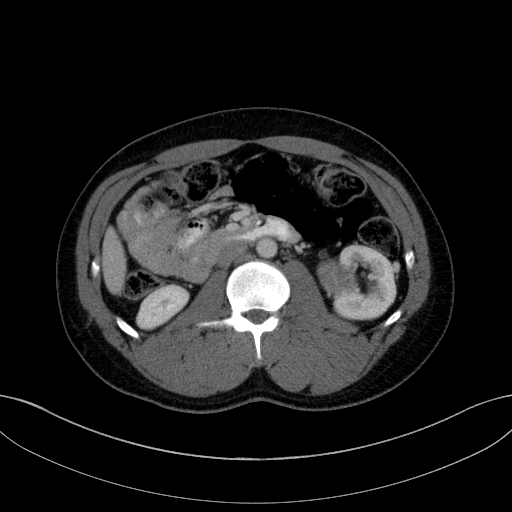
Picture 1: Axial slice of a contrast-enhanced CT (venous phase), soft-tissue window (W 450, L 110), mean of 3 thin slices.
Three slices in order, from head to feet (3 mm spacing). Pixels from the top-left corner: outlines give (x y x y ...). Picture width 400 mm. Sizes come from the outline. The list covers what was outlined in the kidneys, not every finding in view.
| Finding | Details | Position |
|---|---|---|
| Right kidney | 48 × 26 mm, about 190 HU | outline (170 284 179 285 188 291 189 296 187 303 169 320 152 329 143 329 137 325 135 318 140 304 152 292) |
| Edge of the mass in the left kidney | 35 × 28 mm | outline (329 258 337 260 349 267 356 276 357 280 354 290 340 296 329 297 321 285 317 275 318 264) |
| Left kidney | 62 × 52 mm, about 155 HU | outline (353 244 367 246 382 252 391 262 394 270 396 297 384 314 371 320 350 320 337 315 333 309 332 298 353 291 357 278 362 291 367 291 361 273 363 271 367 273 367 270 359 267 355 275 349 267 337 259 344 247) |
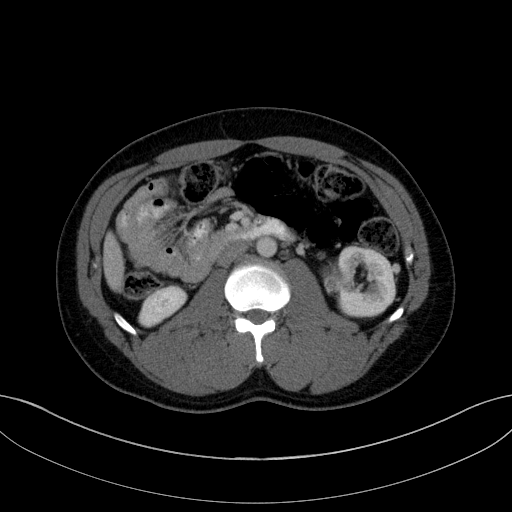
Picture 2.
| Finding | Details | Position |
|---|---|---|
| Right kidney | 44 × 23 mm, mean 190 HU | outline (170 285 175 285 179 286 185 292 186 298 180 309 161 322 149 327 143 326 138 323 138 316 143 301 157 289) |
| Edge of the mass in the left kidney | 25 mm in long axis | outline (331 263 335 263 350 282 346 289 341 290 334 294 330 294 325 290 322 271 324 266) |
| Left kidney | 59 × 50 mm | outline (348 246 370 248 385 255 391 264 396 283 395 299 376 316 350 317 342 314 337 306 334 294 347 289 350 282 335 262 340 252) |
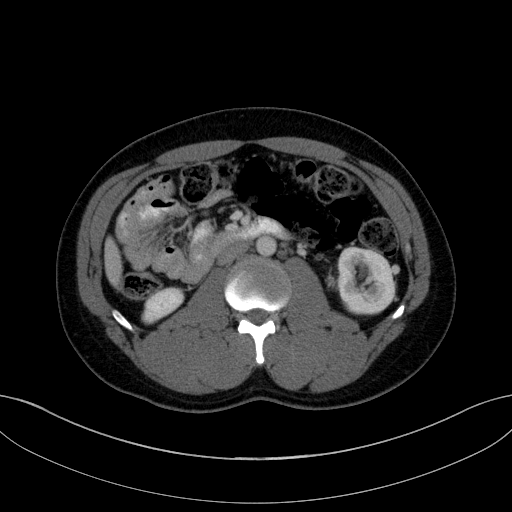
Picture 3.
| Finding | Details | Position |
|---|---|---|
| Right kidney | 39 mm in long axis, mean 190 HU | outline (167 287 180 288 183 294 183 299 177 309 154 323 142 322 141 316 144 304 150 295) |
| Outer part of the mass in the left kidney | 13 × 9 mm | outline (330 275 336 278 336 289 327 287 325 280 326 276) |
| Left kidney | 58 mm in long axis | outline (345 248 371 249 379 252 388 260 396 283 396 292 394 300 382 311 371 315 359 315 350 313 344 308 336 290 336 267 340 253) |